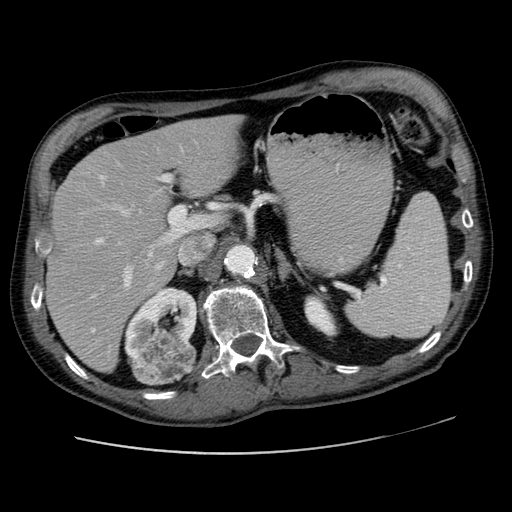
Picture 1: Axial slice of a contrast-enhanced CT, soft-tissue window.
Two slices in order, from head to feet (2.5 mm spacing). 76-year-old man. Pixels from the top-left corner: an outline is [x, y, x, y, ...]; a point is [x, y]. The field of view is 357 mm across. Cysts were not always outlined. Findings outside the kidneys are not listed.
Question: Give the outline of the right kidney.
Answer: Outline [167, 287, 185, 290, 193, 297, 196, 323, 189, 342, 175, 333, 160, 331, 142, 342, 130, 359, 124, 346, 129, 319, 147, 299].
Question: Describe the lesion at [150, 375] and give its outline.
Answer: Tumor in the middle part of the right kidney, 48 mm in long axis; outline [160, 332, 175, 334, 195, 348, 194, 366, 179, 380, 148, 385, 134, 379, 132, 374, 131, 358, 142, 342].
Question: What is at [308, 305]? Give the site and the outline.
Answer: Left kidney, 35 × 17 mm; outline [316, 295, 324, 300, 336, 319, 338, 331, 336, 336, 328, 336, 309, 323, 304, 312, 305, 297].
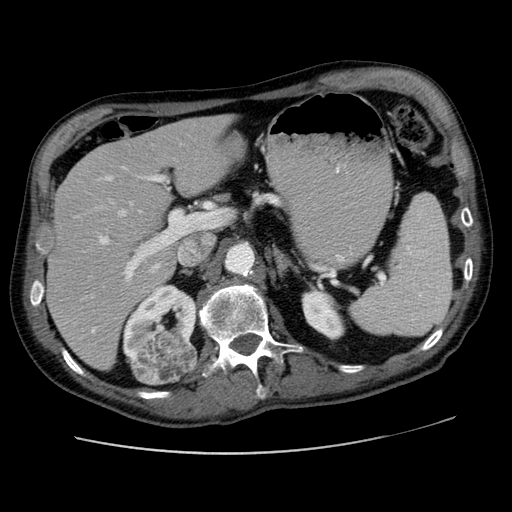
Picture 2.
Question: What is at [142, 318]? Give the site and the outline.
Answer: Right kidney; outline [171, 285, 193, 299, 195, 324, 190, 342, 179, 333, 160, 329, 147, 334, 139, 340, 129, 359, 125, 355, 123, 338, 127, 320, 146, 297, 160, 287].
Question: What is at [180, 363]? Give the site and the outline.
Answer: Tumor in the middle part of the right kidney, 48 × 38 mm; outline [160, 330, 171, 331, 195, 346, 195, 367, 178, 381, 150, 385, 138, 381, 132, 374, 130, 359, 133, 350, 147, 334].
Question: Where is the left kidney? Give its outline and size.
Answer: Outline [317, 290, 332, 297, 343, 320, 344, 330, 342, 336, 329, 338, 307, 323, 302, 309, 303, 294], 40 mm in long axis.
Pathology of the tumor in the middle part of the right kidney: clear cell renal cell carcinoma.